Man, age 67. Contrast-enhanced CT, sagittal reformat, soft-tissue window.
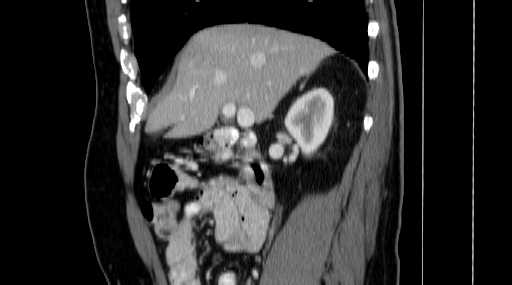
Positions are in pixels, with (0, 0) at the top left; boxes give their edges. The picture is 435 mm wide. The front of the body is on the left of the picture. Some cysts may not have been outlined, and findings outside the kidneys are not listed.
FINDINGS: Right kidney: 60 mm in long axis; box (left=280, top=88, right=334, bottom=155).